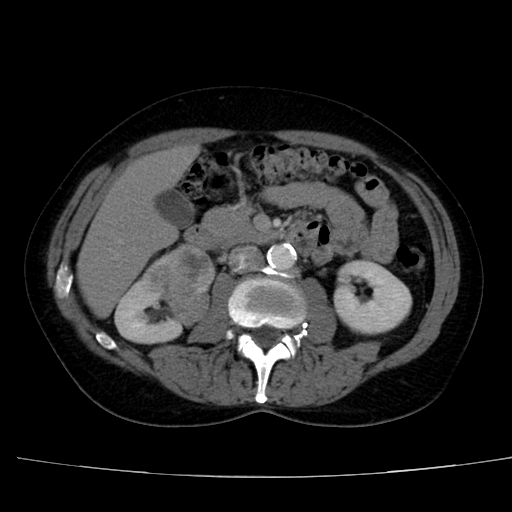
TECHNIQUE: Contrast-enhanced CT, axial slice, soft-tissue window (W 450, L 110).
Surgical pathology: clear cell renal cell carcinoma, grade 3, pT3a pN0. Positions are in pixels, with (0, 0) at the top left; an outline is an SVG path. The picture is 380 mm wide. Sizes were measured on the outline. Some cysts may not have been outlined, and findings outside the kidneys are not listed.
FINDINGS:
1. The right kidney is seen; outline M158 258L153 264L148 267L143 275V283L150 292L159 293L163 300L160 303L162 305L166 304L168 311L171 317L185 326L184 327L182 332L179 337L167 342L153 344H143L129 341L122 338L118 334L115 327L113 317L117 303L119 298L129 286L143 274L146 268L154 260Z.
2. The picture shows the region outlined for the tumor in the right kidney, outline M181 244L206 252L214 269L207 290V309L200 320L188 327L171 317L159 293L150 292L144 282L148 267Z.
3. The left kidney is seen (6.3 × 5.2 cm); outline M359 259L374 262L408 286L412 297L411 309L398 326L383 333L367 335L352 331L340 321L335 310L333 295L337 272L346 262Z.